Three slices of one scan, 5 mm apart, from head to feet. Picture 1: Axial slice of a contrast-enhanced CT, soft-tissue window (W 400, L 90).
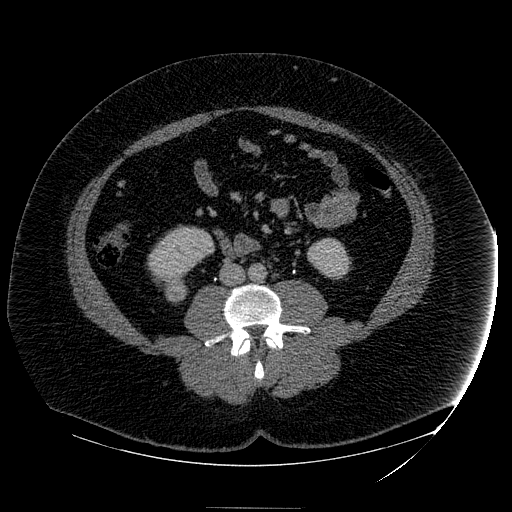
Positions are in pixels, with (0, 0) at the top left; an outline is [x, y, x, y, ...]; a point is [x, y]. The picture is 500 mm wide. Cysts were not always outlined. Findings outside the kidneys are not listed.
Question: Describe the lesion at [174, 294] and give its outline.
Answer: Outer part of the tumor in the right kidney, 2.5 × 2.3 cm; outline [177, 279, 183, 281, 185, 285, 187, 286, 187, 293, 183, 299, 176, 303, 173, 303, 166, 298, 164, 293, 164, 288, 171, 280].
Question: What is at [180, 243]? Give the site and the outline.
Answer: Right kidney, 7.1 cm in long axis, mean 115 HU; outline [182, 225, 198, 227, 210, 234, 214, 245, 213, 253, 204, 257, 188, 271, 183, 280, 171, 279, 164, 287, 163, 283, 154, 279, 146, 264, 147, 257, 154, 245, 168, 231].
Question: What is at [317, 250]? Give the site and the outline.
Answer: Left kidney, 4.7 × 3.8 cm, mean 120 HU; outline [331, 237, 343, 243, 350, 260, 350, 268, 342, 278, 332, 279, 324, 276, 307, 260, 307, 250, 316, 241].
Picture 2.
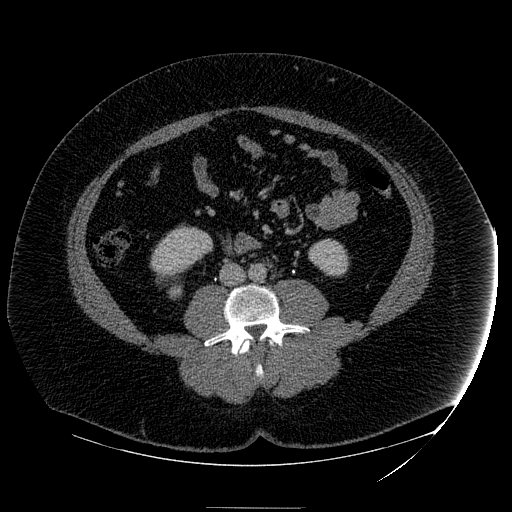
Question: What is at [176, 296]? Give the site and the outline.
Answer: Edge of the tumor in the right kidney, 1.8 × 1.4 cm; outline [174, 284, 180, 284, 182, 287, 182, 294, 180, 298, 170, 299, 168, 296, 167, 291].
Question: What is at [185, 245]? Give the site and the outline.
Answer: Right kidney, 6.7 × 4.3 cm, averaging 115 HU; outline [181, 225, 195, 227, 209, 234, 213, 249, 177, 276, 158, 276, 150, 269, 152, 250, 161, 237].
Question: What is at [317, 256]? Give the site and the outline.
Answer: Left kidney, 4.4 × 3.5 cm, averaging 115 HU; outline [326, 238, 330, 238, 343, 244, 349, 260, 349, 266, 345, 273, 341, 276, 328, 276, 314, 266, 308, 257, 308, 250, 312, 244].
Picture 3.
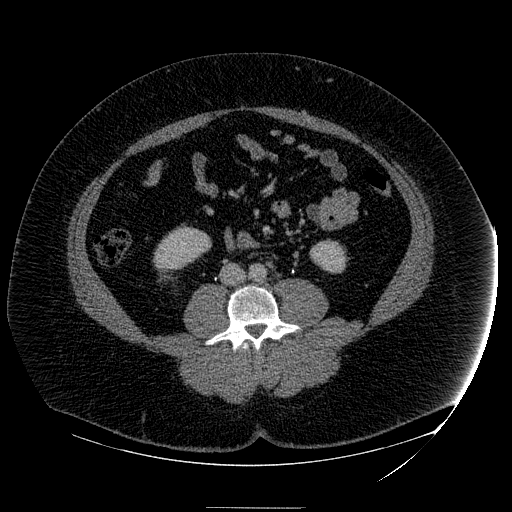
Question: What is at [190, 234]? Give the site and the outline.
Answer: Right kidney, 6.3 × 3.9 cm, averaging 115 HU; outline [192, 227, 210, 237, 212, 245, 210, 250, 183, 269, 161, 273, 154, 268, 154, 249, 174, 228].
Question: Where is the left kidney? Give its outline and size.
Answer: Outline [327, 239, 337, 241, 342, 245, 345, 249, 347, 260, 345, 269, 342, 273, 328, 273, 313, 263, 310, 259, 309, 253, 311, 246, 319, 241], 4.0 × 3.2 cm, mean 115 HU.